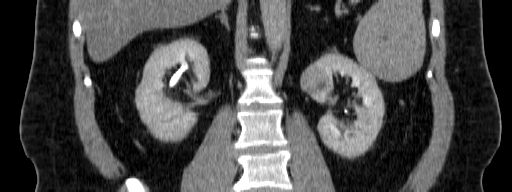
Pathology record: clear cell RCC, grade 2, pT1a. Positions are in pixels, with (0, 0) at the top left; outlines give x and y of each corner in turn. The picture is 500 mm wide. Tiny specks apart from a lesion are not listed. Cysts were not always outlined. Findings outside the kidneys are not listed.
Right kidney: 10.6 × 6.5 cm; <outline>186 36 198 41 206 49 210 75 192 108 197 113 189 133 181 140 166 142 154 137 142 121 135 104 135 91 155 46</outline>. A left renal mass is seen (3.7 × 3.3 cm); <outline>316 61 328 67 332 74 333 88 330 94 315 98 303 91 300 86 300 78 302 71</outline>. Left kidney: <outline>331 49 336 49 371 72 382 92 385 106 382 127 371 147 363 155 344 158 324 145 317 129 320 118 328 108 327 105 316 101 317 97 338 95 331 108 333 114 340 120 356 118 352 108 347 108 349 114 343 110 347 100 354 98 352 92 357 91 350 85 350 80 346 83 344 77 333 76 328 67 317 60</outline>.
Coronal reformat of a contrast-enhanced CT, soft-tissue window.